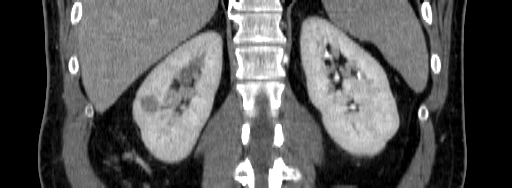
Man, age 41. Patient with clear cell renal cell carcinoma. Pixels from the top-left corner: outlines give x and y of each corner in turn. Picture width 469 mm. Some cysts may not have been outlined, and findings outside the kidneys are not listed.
FINDINGS:
1. Region outlined for the mass in the middle part of the right kidney: <outline>145 95 153 95 159 101 159 108 153 113 144 111 141 108 140 99</outline>.
2. The picture shows the right kidney, 13.0 × 7.0 cm; <outline>214 30 222 38 222 66 212 108 189 155 178 162 164 162 151 154 141 138 132 113 135 95 147 74 170 52 198 33</outline>.
3. Left kidney: 14.2 × 7.4 cm; <outline>309 16 320 16 332 22 369 52 385 71 395 98 399 123 385 147 371 157 350 154 333 141 324 127 318 109 310 100 300 50 301 25</outline>.
Contrast-enhanced CT, coronal reformat, soft-tissue window (W 400, L 90).